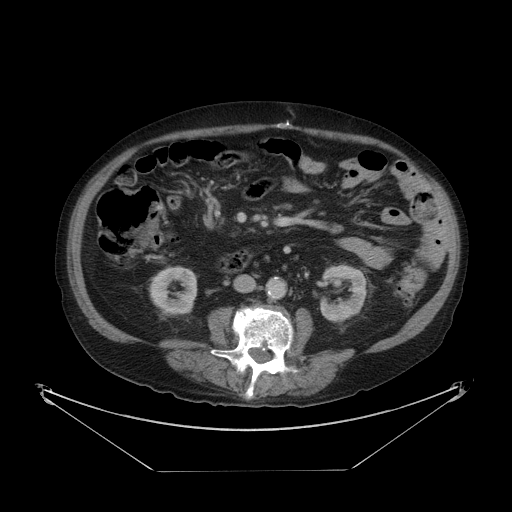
Contrast-enhanced CT (venous phase), axial slice, soft-tissue window.
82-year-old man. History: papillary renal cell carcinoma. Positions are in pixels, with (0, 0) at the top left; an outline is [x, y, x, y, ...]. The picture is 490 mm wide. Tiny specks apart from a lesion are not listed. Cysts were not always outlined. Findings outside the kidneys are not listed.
| Finding | Details | Position |
|---|---|---|
| Right kidney | 50 × 49 mm | outline [178, 266, 193, 272, 196, 277, 197, 291, 190, 312, 170, 315, 164, 313, 154, 305, 151, 300, 148, 288, 151, 278, 158, 271, 167, 267] |
| Left kidney | 57 × 48 mm | outline [344, 264, 360, 270, 364, 274, 366, 294, 359, 313, 341, 322, 333, 322, 321, 313, 320, 296, 327, 296, 333, 301, 340, 297, 345, 298, 350, 292, 347, 286, 342, 291, 331, 291, 334, 288, 331, 284, 325, 287, 319, 285, 327, 267] |